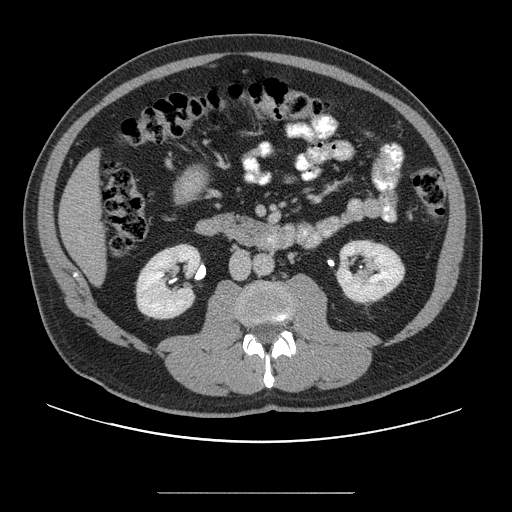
Picture 1: Axial slice of a contrast-enhanced CT, soft-tissue window (W 400, L 40).
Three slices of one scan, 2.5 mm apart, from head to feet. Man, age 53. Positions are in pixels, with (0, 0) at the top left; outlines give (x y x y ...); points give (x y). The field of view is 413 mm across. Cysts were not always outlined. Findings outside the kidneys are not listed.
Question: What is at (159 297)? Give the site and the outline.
Answer: Right kidney, 6.8 × 5.0 cm; outline (180 244 193 246 199 253 201 264 198 280 189 281 194 295 191 307 166 319 149 317 141 313 136 301 136 284 141 268 155 254 167 247).
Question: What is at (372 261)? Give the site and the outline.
Answer: Left kidney, 5.7 × 5.2 cm; outline (369 240 387 245 403 263 402 281 376 301 354 302 345 297 335 273 339 251 351 241).
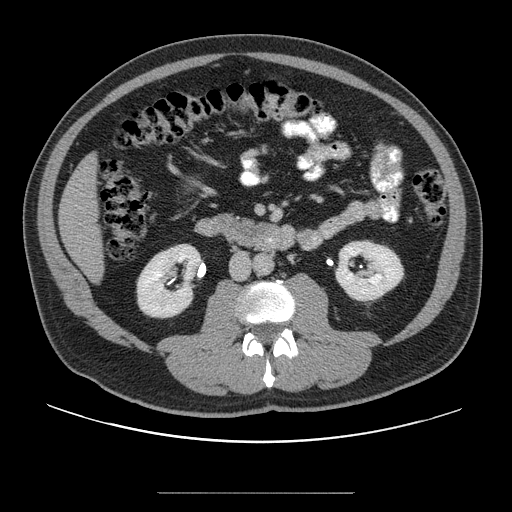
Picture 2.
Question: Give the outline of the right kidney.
Answer: Outline (187 244 193 246 202 261 198 277 192 281 194 285 191 304 178 314 165 318 153 317 140 311 137 301 137 282 146 263 156 254 171 246), 6.8 × 4.8 cm.
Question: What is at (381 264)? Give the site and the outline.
Answer: Left kidney, 5.7 × 4.9 cm; outline (366 240 386 245 400 259 403 278 381 297 366 301 349 297 338 284 335 275 338 252 352 241).
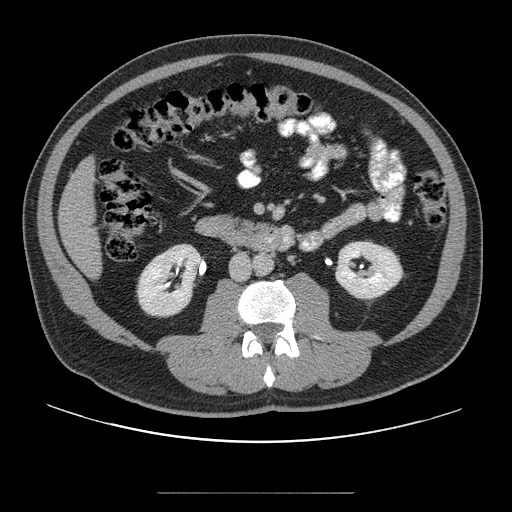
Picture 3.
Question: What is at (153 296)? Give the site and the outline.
Answer: Right kidney, 6.7 cm in long axis; outline (181 244 191 245 202 260 188 305 177 313 165 317 153 316 142 311 137 296 140 272 154 256 169 247).
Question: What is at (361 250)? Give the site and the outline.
Answer: Left kidney, 5.6 × 4.7 cm; outline (355 241 368 241 387 246 399 259 403 276 398 284 378 297 353 297 338 284 335 275 338 252 344 245).